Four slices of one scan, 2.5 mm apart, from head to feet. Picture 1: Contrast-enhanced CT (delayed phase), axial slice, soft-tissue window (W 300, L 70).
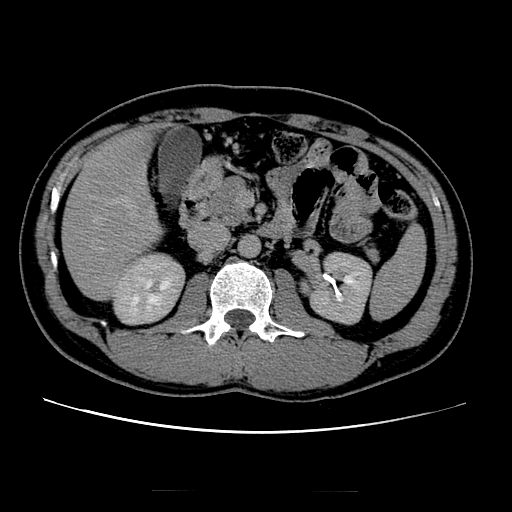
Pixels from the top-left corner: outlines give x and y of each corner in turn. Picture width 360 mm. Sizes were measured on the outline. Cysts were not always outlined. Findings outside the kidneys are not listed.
FINDINGS:
1. The right kidney is seen (59 mm in long axis, about 115 HU); <outline>160 252 170 255 185 271 185 282 169 313 150 323 131 325 120 321 114 314 111 301 117 278 131 261 143 255</outline>.
2. The picture shows the left kidney, 53 × 52 mm, mean 110 HU; <outline>334 252 361 258 371 269 371 282 362 316 352 324 336 322 318 315 300 289 301 279 313 271 325 255</outline>.
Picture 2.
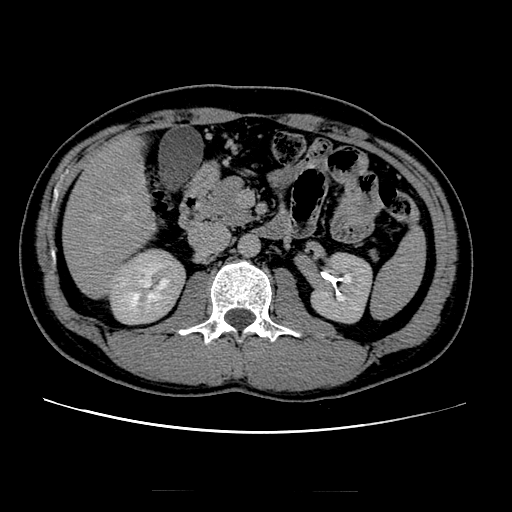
FINDINGS:
1. Right kidney: 61 mm in long axis, averaging 115 HU; <outline>149 248 160 248 171 253 182 264 186 274 185 283 172 309 161 318 149 323 127 324 116 320 108 295 111 278 120 264</outline>.
2. The picture shows the left kidney, 52 mm in long axis, averaging 120 HU; <outline>337 252 363 258 369 263 372 274 363 314 352 323 328 319 319 315 310 303 312 289 307 278 322 266 326 256</outline>.
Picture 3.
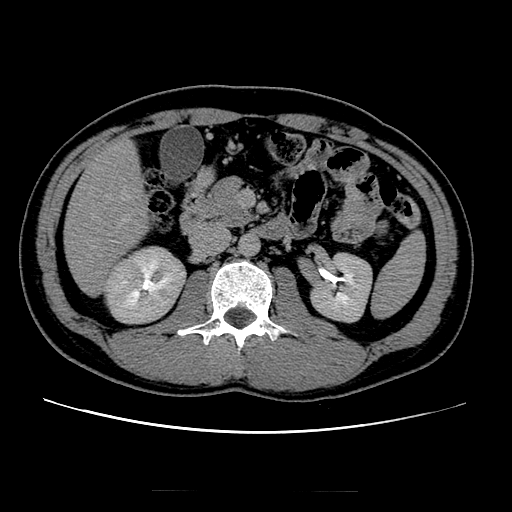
FINDINGS:
1. The picture shows the right kidney, 62 × 50 mm, about 115 HU; <outline>145 246 165 248 182 262 186 270 185 283 172 308 161 318 146 323 129 324 116 320 103 296 107 278 115 264</outline>.
2. The left kidney is seen (51 × 46 mm, averaging 125 HU); <outline>339 252 349 253 366 260 372 273 363 314 353 322 337 321 323 316 312 306 309 297 309 276 324 259</outline>.
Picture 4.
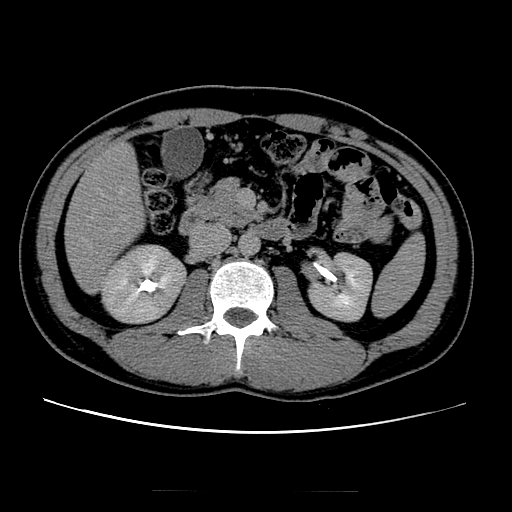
FINDINGS:
1. Right kidney: 65 × 53 mm, about 125 HU; <outline>155 244 163 246 181 260 187 273 185 283 173 304 159 318 145 323 127 323 115 319 101 303 100 291 103 275 117 258 133 246</outline>.
2. The left kidney is seen (50 mm in long axis); <outline>340 252 362 258 369 264 372 272 364 313 354 321 336 320 323 315 311 304 307 292 308 279 327 258</outline>.